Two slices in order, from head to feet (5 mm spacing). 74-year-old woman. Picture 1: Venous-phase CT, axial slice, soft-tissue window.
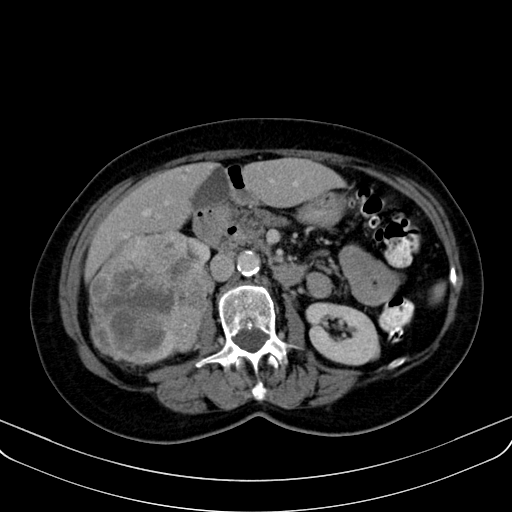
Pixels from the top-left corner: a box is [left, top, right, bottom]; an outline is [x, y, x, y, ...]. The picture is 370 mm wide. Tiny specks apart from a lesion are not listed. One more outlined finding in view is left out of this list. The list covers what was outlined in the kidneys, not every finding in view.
[{"finding": "tumor in the right kidney", "details": "109 mm in long axis", "outline": "[171, 230, 179, 231, 207, 246, 208, 257, 204, 266, 214, 286, 208, 296, 209, 305, 202, 315, 196, 340, 190, 350, 173, 352, 155, 362, 137, 364, 115, 360, 94, 347, 90, 334, 88, 286, 116, 247, 136, 236, 156, 235]"}, {"finding": "right kidney", "box": "[164, 353, 174, 358]"}, {"finding": "left kidney", "details": "63 mm in long axis", "outline": "[314, 303, 331, 303, 363, 312, 372, 321, 377, 333, 378, 357, 360, 364, 348, 364, 325, 356, 311, 343, 311, 325, 306, 316, 307, 307]"}]
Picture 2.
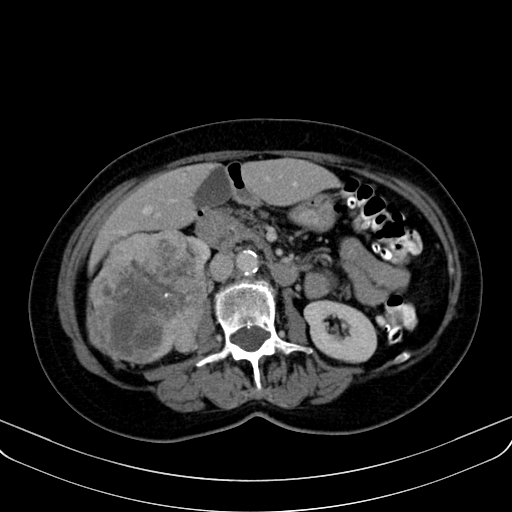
[{"finding": "tumor in the right kidney", "details": "110 mm in long axis", "outline": "[173, 229, 207, 245, 208, 256, 204, 263, 204, 274, 209, 290, 195, 331, 193, 350, 183, 352, 173, 348, 158, 359, 142, 364, 123, 359, 114, 360, 90, 344, 86, 325, 87, 310, 90, 306, 88, 288, 101, 270, 104, 259, 115, 242, 136, 233, 156, 233]"}, {"finding": "left kidney", "details": "60 mm in long axis", "outline": "[327, 300, 348, 305, 362, 312, 376, 332, 376, 347, 372, 355, 365, 360, 352, 362, 323, 352, 315, 346, 311, 338, 310, 327, 304, 317, 305, 306, 314, 301]"}]
The tumor in the right kidney proved to be clear cell renal cell carcinoma.